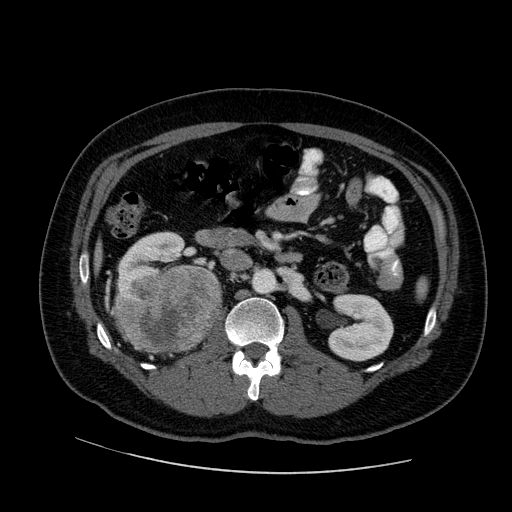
Picture 1: Axial slice of a contrast-enhanced CT, soft-tissue window (W 450, L 110). 412 mm wide.
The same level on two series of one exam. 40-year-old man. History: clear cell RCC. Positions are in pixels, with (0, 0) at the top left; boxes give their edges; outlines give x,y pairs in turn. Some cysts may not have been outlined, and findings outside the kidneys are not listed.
The picture shows the right kidney (part 1 of 2), outline (160,231,174,232,185,241,192,254,179,259,179,263,185,264,135,274,117,291,117,264,135,241). Right kidney (part 2 of 2): box (left=191, top=258, right=197, bottom=265). Region outlined for the mass in the right kidney: outline (177,265,192,265,212,271,220,284,220,313,195,348,166,353,141,351,133,349,117,330,111,314,118,289,134,274). The picture shows the left kidney, 59 × 54 mm; outline (366,295,377,299,392,324,392,334,386,349,366,360,355,361,339,356,330,349,328,340,332,331,361,321,336,311,334,304,336,296).
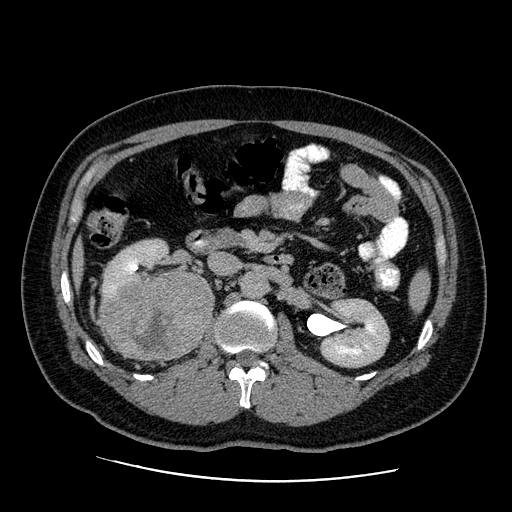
Picture 2: Delayed-phase CT, axial slice, soft-tissue window (W 360, L 60). 397 mm wide.
The picture shows the right kidney, outline (160,238,167,243,170,253,175,252,186,265,187,270,174,268,144,277,127,278,118,283,111,293,101,298,100,288,105,263,134,242). The region outlined for the mass in the right kidney is seen; outline (180,269,194,273,207,281,214,297,210,323,197,347,179,358,143,361,125,358,107,345,96,322,101,299,112,293,118,283,134,276,144,278). The left kidney is seen (57 mm in long axis); outline (361,299,370,302,381,313,390,337,384,353,377,360,357,368,341,367,325,359,320,351,320,344,331,316,330,308,336,301).